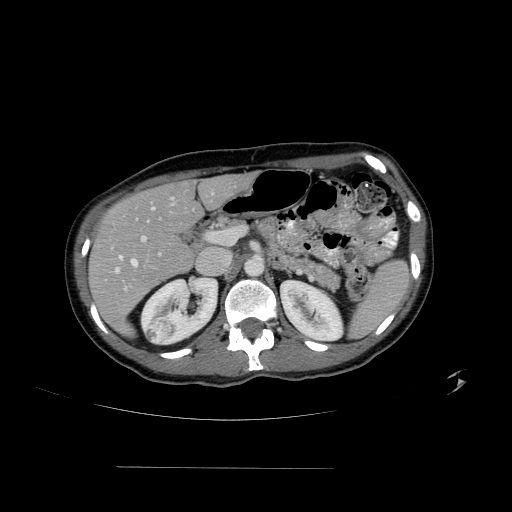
Picture 1: Contrast-enhanced CT (venous phase), axial slice, soft-tissue window.
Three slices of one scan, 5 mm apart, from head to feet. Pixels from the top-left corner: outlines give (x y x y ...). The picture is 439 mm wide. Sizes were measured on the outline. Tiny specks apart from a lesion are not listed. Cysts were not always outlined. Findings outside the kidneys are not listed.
Region outlined for the mass in the right kidney: outline (153 318 167 318 175 327 171 339 164 345 151 343 144 335 145 328). The right kidney is seen (77 × 50 mm); outline (195 277 216 280 218 290 212 317 198 331 187 338 165 345 176 328 168 318 159 316 152 318 143 331 140 318 144 304 165 283 179 278 187 281). The picture shows the left kidney, 70 mm in long axis; outline (285 280 297 280 324 290 338 308 343 323 342 337 329 341 318 340 298 331 283 310 281 283).
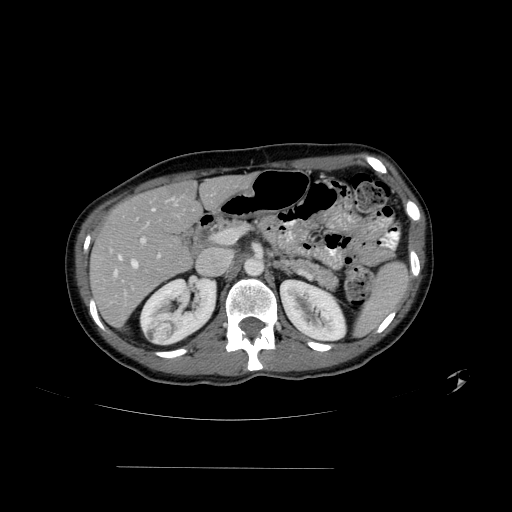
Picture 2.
Region outlined for the mass in the right kidney: outline (157 317 170 320 174 326 174 331 171 338 162 345 152 343 144 336 144 332 151 319). Right kidney: 76 × 50 mm; outline (178 278 186 281 198 278 214 280 216 284 214 309 198 330 177 342 164 345 171 338 175 325 170 320 158 316 152 318 142 332 140 315 144 304 165 283). The left kidney is seen (71 mm in long axis); outline (288 279 300 280 330 293 345 318 345 336 335 340 320 340 297 329 283 308 281 283).
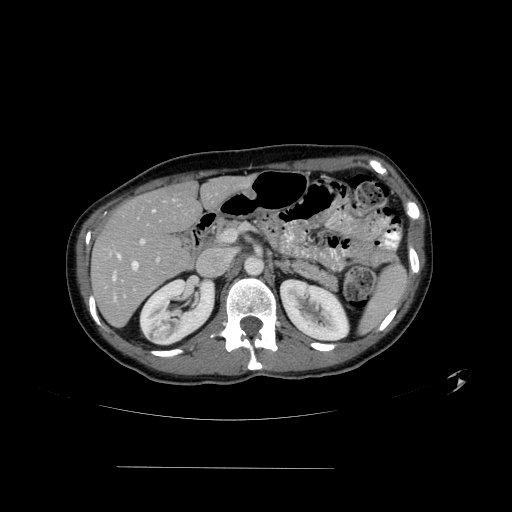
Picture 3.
The picture shows the region outlined for the mass in the right kidney, outline (157 318 169 320 173 328 170 337 161 343 155 343 147 337 151 323). The picture shows the right kidney, 75 mm in long axis; outline (179 278 192 283 202 280 212 281 214 286 212 311 195 331 171 344 157 344 170 338 174 330 169 320 158 317 151 322 146 338 139 323 140 312 154 292). The left kidney is seen (72 × 42 mm); outline (289 279 300 280 328 290 337 297 345 311 349 326 345 337 323 340 313 338 298 330 283 307 280 287 283 281).
Tissue diagnosis of the mass in the right kidney: clear cell renal cell carcinoma.